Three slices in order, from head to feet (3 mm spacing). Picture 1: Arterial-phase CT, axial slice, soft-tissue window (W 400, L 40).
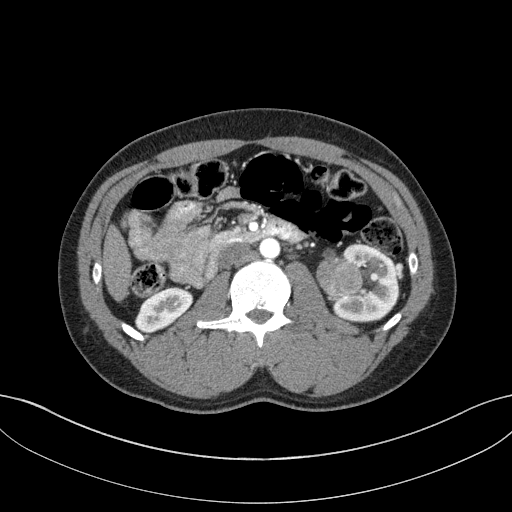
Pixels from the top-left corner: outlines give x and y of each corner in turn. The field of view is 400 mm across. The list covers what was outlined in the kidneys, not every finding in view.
- Right kidney: 49 mm in long axis; <outline>169 288 180 288 190 293 191 304 171 323 153 331 143 331 137 328 136 317 145 300</outline>
- Mass in the left kidney: 37 × 34 mm, averaging 80 HU; <outline>333 254 355 264 361 276 361 284 355 294 338 299 328 299 318 281 317 270 320 263 328 255</outline>
- Left kidney: 63 × 54 mm; <outline>353 244 372 247 384 253 395 264 398 296 392 309 377 320 351 321 337 315 333 309 334 300 354 295 362 285 362 276 355 264 341 256</outline>
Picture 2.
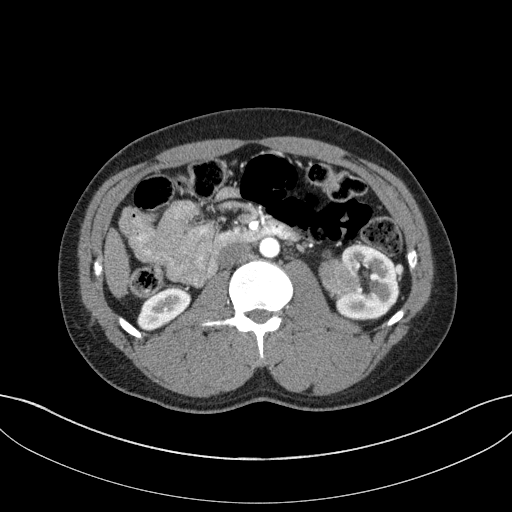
- Right kidney: 46 mm in long axis; <outline>176 288 189 295 186 308 169 322 152 329 139 326 138 316 144 302 157 293</outline>
- Edge of the mass in the left kidney: 33 × 27 mm; <outline>332 258 337 259 352 268 355 274 358 276 358 284 355 290 348 294 339 297 333 297 330 296 323 285 319 274 319 269 321 264 324 261</outline>
- Left kidney: 61 mm in long axis; <outline>351 245 372 247 385 254 395 266 398 287 396 301 377 318 352 319 342 315 336 307 335 298 354 291 359 284 358 276 339 259 344 249</outline>
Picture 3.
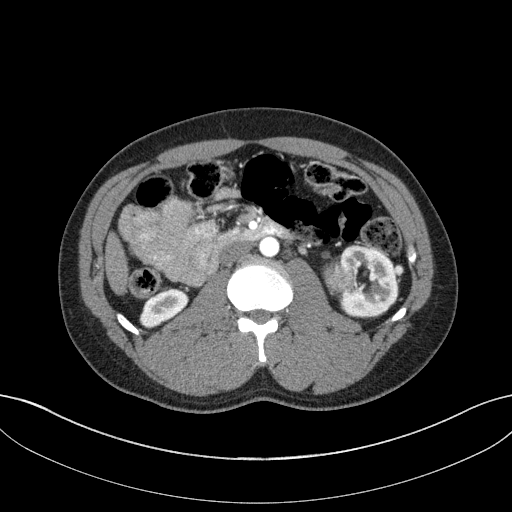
- Right kidney: 42 × 22 mm; <outline>171 289 179 290 186 296 187 300 185 305 173 317 152 326 146 326 141 323 140 317 147 300</outline>
- Edge of the mass in the left kidney: 25 × 22 mm; <outline>331 263 337 263 348 271 352 278 348 289 337 294 330 293 325 283 325 267</outline>
- Left kidney: 59 mm in long axis; <outline>349 246 361 246 383 252 393 263 397 283 396 300 387 310 377 316 351 316 341 307 338 294 348 289 353 278 338 263 342 252</outline>
Tissue diagnosis of the mass in the left kidney: chromophobe renal cell carcinoma.